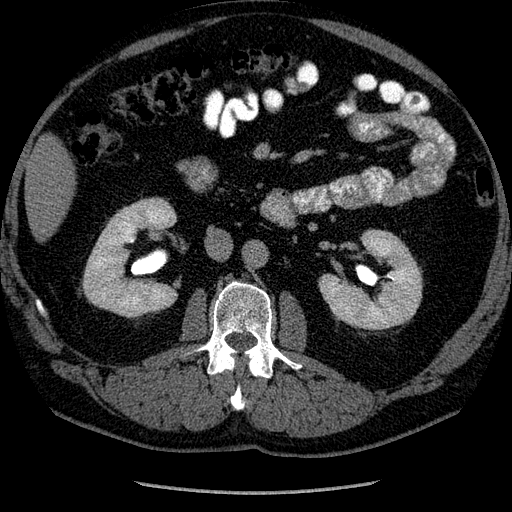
Picture 1: Axial slice of a contrast-enhanced CT (delayed phase), soft-tissue window (W 450, L 110).
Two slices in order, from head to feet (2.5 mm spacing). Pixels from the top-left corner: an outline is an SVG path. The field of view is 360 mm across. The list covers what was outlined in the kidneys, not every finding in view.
| Finding | Details | Position |
|---|---|---|
| Right kidney | 9.1 cm in long axis, mean 185 HU | outline M161 197L172 205L176 214V222L167 230L174 237L173 243L165 235L162 240L147 241L144 231H139L135 244L127 245L131 251L125 264V274L130 276V264L135 257L158 246L164 248L169 257L165 266L150 276L168 285L175 282L176 300L158 313L137 318L119 316L88 302L81 281L88 255L104 225L124 206L142 198Z |
| Left kidney | 7.4 × 7.2 cm, about 170 HU | outline M368 229L386 230L399 237L416 261L422 278L421 299L415 314L409 321L383 330L361 329L337 320L323 299L318 285V279L324 273H336L333 265L336 261L341 264L344 274L349 281L362 287L370 295L373 294L374 288L362 284L356 276L354 267L359 260L349 256L356 253L352 249L355 245L360 250H364L360 236Z |
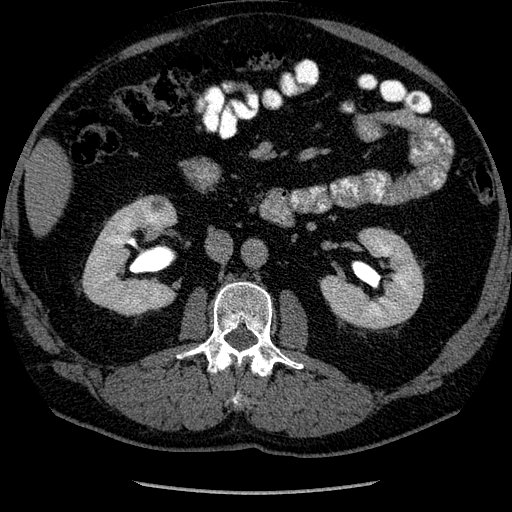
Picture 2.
| Finding | Details | Position |
|---|---|---|
| Right kidney | 9.1 × 6.9 cm | outline M148 195L163 196L169 200L176 212L177 222L171 228L174 236L163 234L147 242H143L141 230L135 236L141 247L162 241L172 247L175 256L171 266L157 273L145 275L156 276L160 282L169 286L173 284L176 294L174 300L158 310L138 316L120 315L93 303L82 290L81 279L86 259L104 223L116 210L135 199Z |
| Outer part of the cyst in the right kidney | 1.2 × 0.9 cm | outline M156 197H163V208L157 211L151 210V200Z |
| Left kidney | 7.4 × 7.3 cm, mean 185 HU | outline M370 227L393 231L409 245L421 269L423 279L422 298L414 315L402 323L379 330L366 329L337 318L324 299L319 282L327 274H335V263L342 268L348 281L359 285V279L351 269V261L354 259L365 261L383 275L389 272V269L381 268L378 259L367 251H355L351 249L353 244L363 247L358 240L359 231Z |